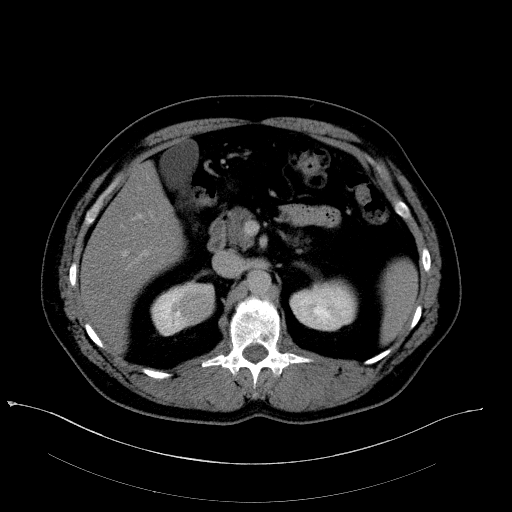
Axial slice of a contrast-enhanced CT, soft-tissue window.
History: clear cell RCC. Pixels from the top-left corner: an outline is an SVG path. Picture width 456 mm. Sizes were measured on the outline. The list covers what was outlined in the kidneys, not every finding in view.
- Right kidney: outline M191 280L211 283L214 295L195 288L184 292L179 300L180 317L194 325L167 336L158 333L150 311L156 296L172 286Z
- Mass in the upper pole of the right kidney: 3.6 × 3.1 cm; outline M197 289L213 293L215 308L210 317L201 322L191 324L185 322L180 316L178 304L184 292Z
- Left kidney: 6.2 cm in long axis; outline M338 278L345 280L353 288L358 303L354 320L334 331H323L307 327L296 318L289 304L293 292L319 280Z